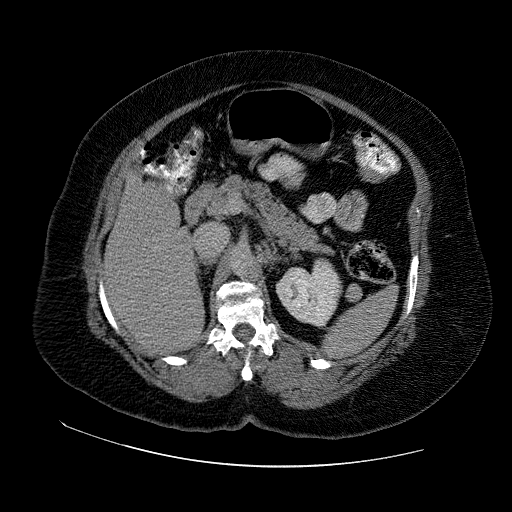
Delayed-phase CT, axial slice, soft-tissue window (W 400, L 90).
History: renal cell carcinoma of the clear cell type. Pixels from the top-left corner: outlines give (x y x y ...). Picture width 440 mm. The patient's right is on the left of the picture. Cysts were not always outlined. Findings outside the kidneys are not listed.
- Left kidney: 59 mm in long axis, mean 150 HU; outline (323 258 338 272 342 290 331 318 325 325 318 326 292 317 278 298 276 285 289 268 300 267 310 272 313 261)